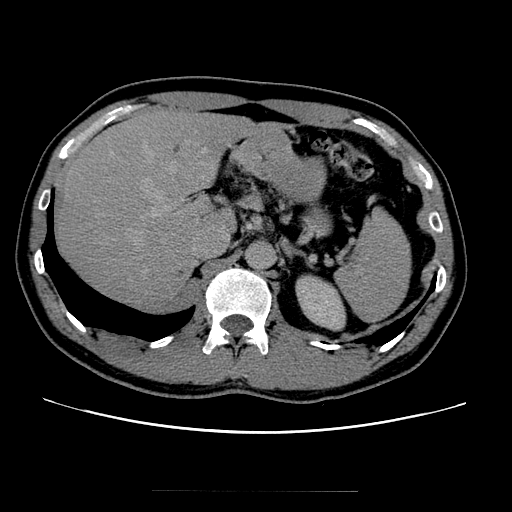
Delayed-phase CT, axial slice, soft-tissue window (W 300, L 70).
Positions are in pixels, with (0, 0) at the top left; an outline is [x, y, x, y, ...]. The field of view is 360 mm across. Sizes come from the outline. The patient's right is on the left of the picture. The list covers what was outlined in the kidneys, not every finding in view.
The left kidney is seen (48 × 29 mm, averaging 100 HU); outline [308, 273, 316, 275, 337, 290, 346, 313, 346, 323, 342, 330, 334, 331, 310, 321, 304, 315, 295, 293, 296, 279, 301, 274].